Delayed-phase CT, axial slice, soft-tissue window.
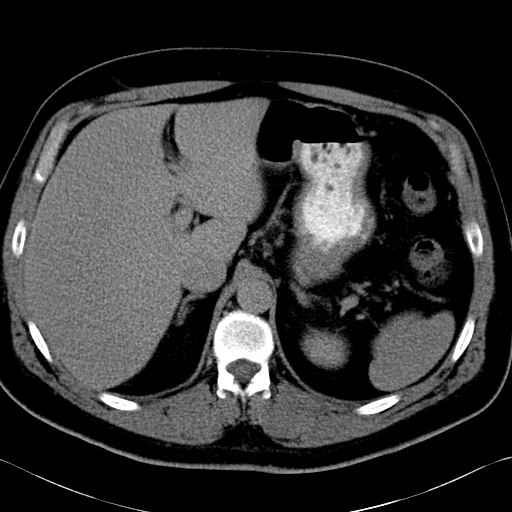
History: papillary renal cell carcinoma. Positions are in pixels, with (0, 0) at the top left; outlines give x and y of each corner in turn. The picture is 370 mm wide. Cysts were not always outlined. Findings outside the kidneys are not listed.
FINDINGS: Left kidney: 3.7 × 2.8 cm; <outline>308 328 326 330 344 337 349 352 347 361 335 367 324 367 311 362 304 353 301 344</outline>.